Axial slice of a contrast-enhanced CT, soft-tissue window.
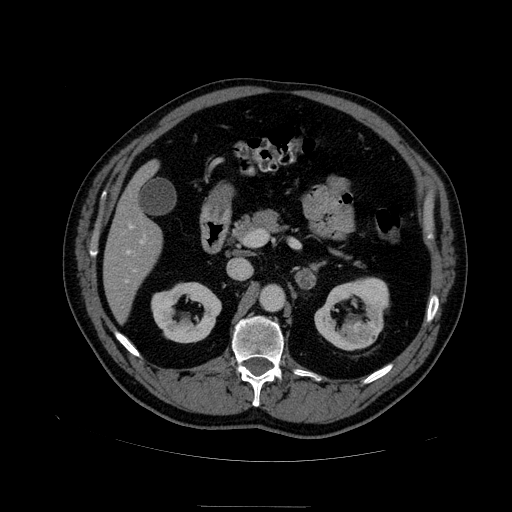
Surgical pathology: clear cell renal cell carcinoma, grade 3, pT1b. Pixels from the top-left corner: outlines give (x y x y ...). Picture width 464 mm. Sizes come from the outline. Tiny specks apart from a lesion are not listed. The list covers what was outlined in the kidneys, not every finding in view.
The right kidney is seen (64 mm in long axis); outline (179 282 198 282 207 286 221 303 213 328 208 336 196 342 180 343 166 338 153 317 152 296). Left kidney: outline (363 276 380 278 388 288 389 305 383 314 383 327 377 336 371 324 363 321 366 318 364 315 361 319 347 318 344 321 349 312 347 309 355 315 362 315 365 312 362 302 358 301 355 307 348 299 335 305 338 312 332 310 330 314 336 320 337 326 341 326 341 333 346 341 362 348 346 350 336 347 318 333 315 327 315 312 323 304 329 291 334 286). A tumor in the upper pole of the left kidney is seen (34 × 24 mm); outline (347 318 362 320 371 324 376 339 365 347 358 347 346 341 342 333 342 325).